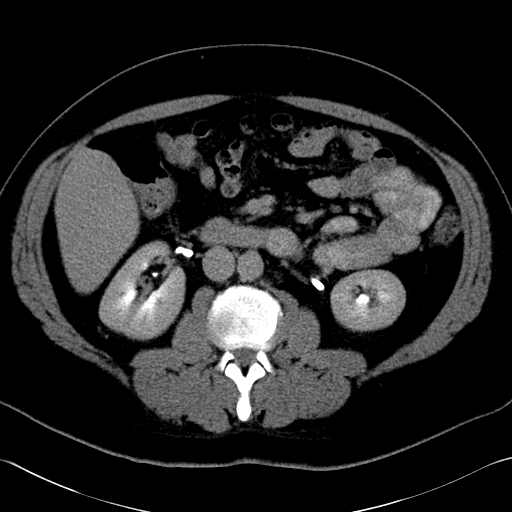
Delayed-phase CT, axial slice, soft-tissue window.
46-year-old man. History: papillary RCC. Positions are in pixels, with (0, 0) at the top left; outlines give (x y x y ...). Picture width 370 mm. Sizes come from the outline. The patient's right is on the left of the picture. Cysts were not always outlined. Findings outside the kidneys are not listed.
The right kidney is seen (7.5 × 5.5 cm); outline (152 241 163 241 168 245 186 278 184 301 174 322 162 334 147 339 131 338 109 328 99 316 100 302 108 283 136 249). Left kidney: 5.5 cm in long axis; outline (367 269 380 269 393 273 404 287 405 303 399 316 392 324 374 330 354 331 336 321 331 307 330 294 340 278).